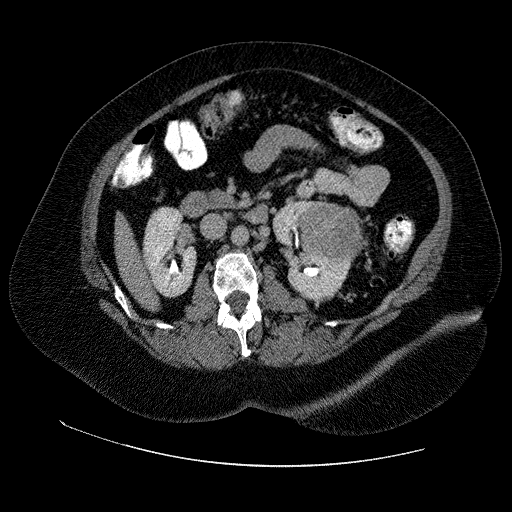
TECHNIQUE: Delayed-phase CT, axial slice, soft-tissue window (W 400, L 90).
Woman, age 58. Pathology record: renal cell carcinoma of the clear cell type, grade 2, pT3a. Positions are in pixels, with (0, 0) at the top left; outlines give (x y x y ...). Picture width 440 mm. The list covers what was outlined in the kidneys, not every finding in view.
FINDINGS:
1. The right kidney is seen (78 × 46 mm); outline (163 207 179 210 189 241 194 246 196 254 195 267 188 288 174 297 166 297 155 288 143 256 143 240 148 219 154 210).
2. The picture shows the left kidney, outline (313 202 298 217 300 243 306 252 321 261 352 261 339 290 333 298 318 304 303 298 292 288 287 277 289 267 281 252 283 246 278 242 272 228 274 216 287 203).
3. Mass in the left kidney: 63 × 51 mm, mean 90 HU; outline (311 203 334 203 354 210 366 244 353 260 322 260 312 257 304 250 300 236 299 217).